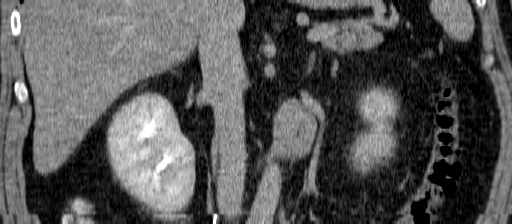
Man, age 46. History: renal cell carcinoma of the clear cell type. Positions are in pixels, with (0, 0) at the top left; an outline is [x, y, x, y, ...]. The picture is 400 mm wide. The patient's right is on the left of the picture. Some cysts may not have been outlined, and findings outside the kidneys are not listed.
FINDINGS:
1. Right kidney: 99 mm in long axis, mean 145 HU; outline [140, 93, 159, 93, 171, 102, 181, 133, 188, 138, 194, 150, 193, 194, 186, 207, 177, 213, 154, 213, 132, 197, 111, 169, 107, 139, 112, 116, 120, 106].
2. Left kidney: 69 × 34 mm, mean 90 HU; outline [379, 86, 391, 90, 397, 102, 397, 113, 392, 123, 396, 146, 393, 155, 363, 172, 355, 168, 350, 158, 352, 143, 358, 135, 369, 130, 371, 127, 360, 114, 358, 102, 361, 93].
Delayed-phase CT, coronal reformat, soft-tissue window (W 360, L 60).